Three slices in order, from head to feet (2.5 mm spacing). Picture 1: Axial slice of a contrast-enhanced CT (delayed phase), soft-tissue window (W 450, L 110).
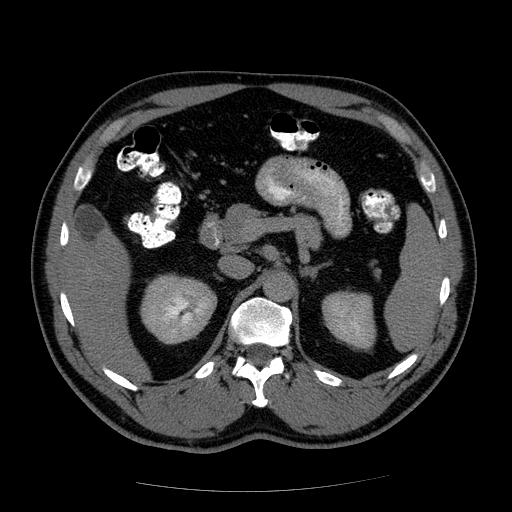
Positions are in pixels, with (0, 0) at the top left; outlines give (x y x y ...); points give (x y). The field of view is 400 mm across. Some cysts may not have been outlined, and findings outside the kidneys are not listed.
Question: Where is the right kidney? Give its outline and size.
Answer: Outline (171 272 202 280 215 293 217 299 208 323 195 338 176 344 164 344 158 341 142 323 139 313 147 280 158 274), 63 × 56 mm.
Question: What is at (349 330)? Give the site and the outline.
Answer: Left kidney, 56 mm in long axis; outline (349 290 365 292 372 296 376 335 370 350 350 347 331 335 324 324 321 306 327 294).
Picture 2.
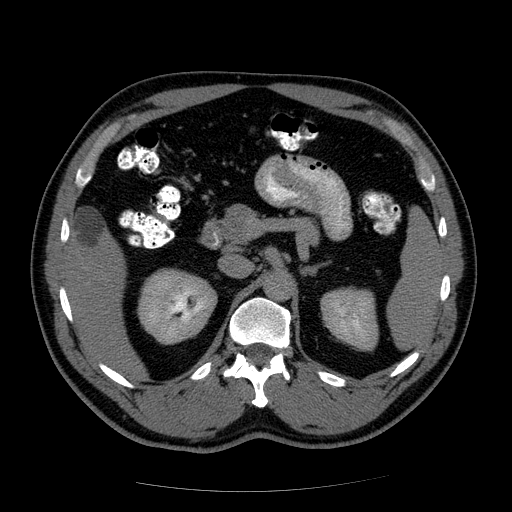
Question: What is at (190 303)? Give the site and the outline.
Answer: Right kidney, 65 mm in long axis; outline (161 268 175 268 200 276 208 281 217 295 217 302 204 328 194 337 171 345 160 344 147 333 136 311 140 288 145 278).
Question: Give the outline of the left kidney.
Answer: Outline (350 286 372 291 378 338 371 351 358 350 336 340 325 327 320 301 326 292), 58 × 46 mm.
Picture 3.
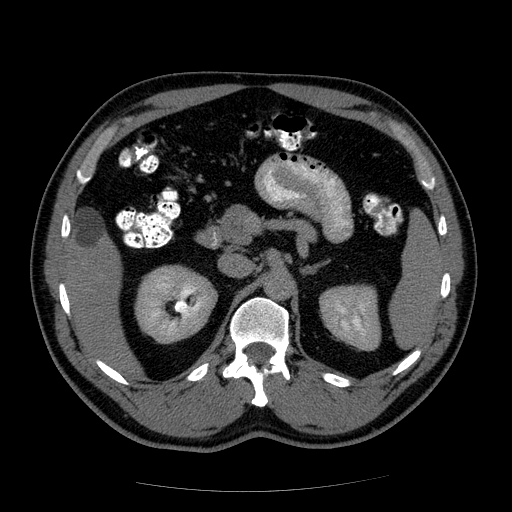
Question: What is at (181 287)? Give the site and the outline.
Answer: Right kidney, 68 mm in long axis; outline (179 264 205 276 216 290 217 300 206 323 196 333 171 344 161 344 140 330 134 314 134 303 142 276 160 266).
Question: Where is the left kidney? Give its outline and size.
Answer: Outline (364 283 375 288 380 326 378 347 372 350 359 350 332 337 320 315 319 299 326 289), 61 × 49 mm.